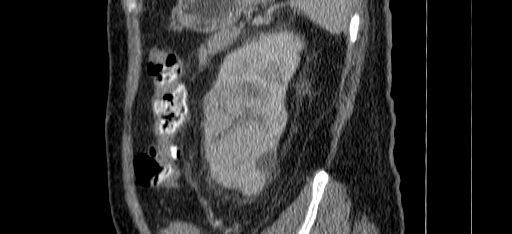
Sagittal reformat of a contrast-enhanced CT, soft-tissue window (W 360, L 60).
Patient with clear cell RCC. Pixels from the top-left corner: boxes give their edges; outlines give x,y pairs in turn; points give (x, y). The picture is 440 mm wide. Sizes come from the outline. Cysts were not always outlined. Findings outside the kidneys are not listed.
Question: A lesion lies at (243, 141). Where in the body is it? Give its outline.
Answer: Cyst in the left kidney (no. 1), 10.3 × 7.8 cm; outline (242,82,251,87,269,87,284,96,288,116,276,148,277,167,257,195,244,196,235,189,224,188,210,177,209,164,204,157,202,104,203,95,214,84,223,86).
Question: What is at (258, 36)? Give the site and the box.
Answer: Cyst in the left kidney (no. 2), 1.1 cm in long axis, averaging 15 HU; box (left=251, top=30, right=261, bottom=41).
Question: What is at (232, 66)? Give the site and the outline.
Answer: Left kidney, 8.7 × 5.4 cm, mean 90 HU; outline (280,28,290,28,303,35,305,48,299,54,298,67,285,97,269,86,252,86,242,81,223,85,215,83,223,58,247,40,258,42,262,33).